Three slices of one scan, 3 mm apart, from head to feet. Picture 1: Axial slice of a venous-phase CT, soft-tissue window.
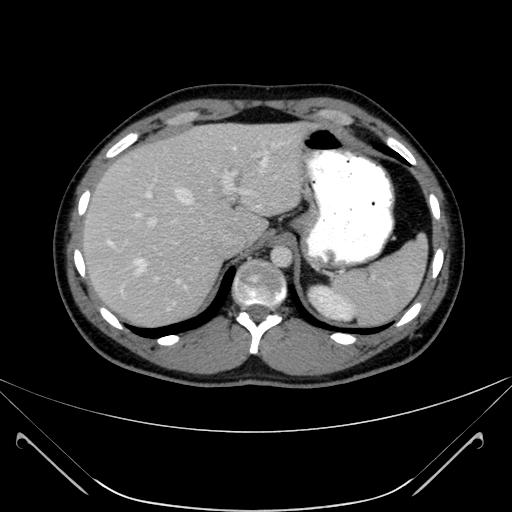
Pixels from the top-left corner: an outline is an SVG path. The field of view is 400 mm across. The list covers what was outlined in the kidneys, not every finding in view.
The picture shows the left kidney, 4.3 × 2.4 cm; outline M324 284L348 297L355 308L354 318L347 322L325 319L308 301L306 292L308 286Z.
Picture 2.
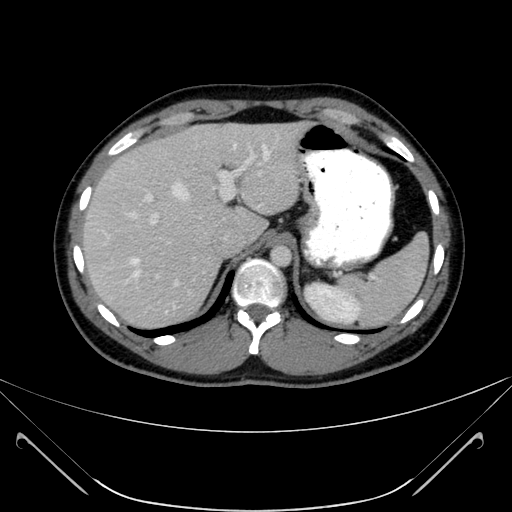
The left kidney is seen (5.0 cm in long axis); outline M319 280L337 285L353 294L361 304L357 320L354 323H327L320 319L303 298L304 284Z.
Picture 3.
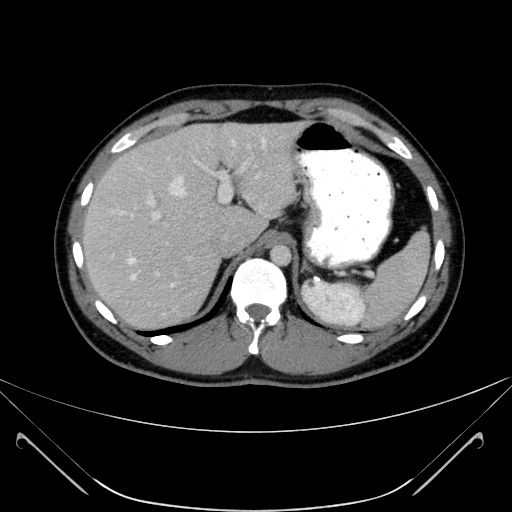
The picture shows the left kidney, 5.5 × 3.8 cm; outline M318 276L328 282L339 280L357 286L366 305L360 322L346 326L320 321L301 299L303 280Z.